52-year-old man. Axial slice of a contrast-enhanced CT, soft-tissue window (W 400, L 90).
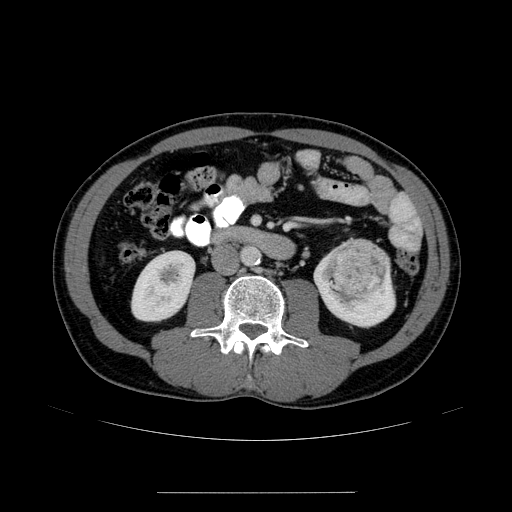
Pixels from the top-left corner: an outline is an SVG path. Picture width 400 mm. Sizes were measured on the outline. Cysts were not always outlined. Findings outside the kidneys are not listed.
- Right kidney: 66 × 43 mm, averaging 185 HU; outline M164 252L188 253L195 262V270L187 298L179 311L158 322L135 319L131 309L133 286L144 267Z
- Left kidney: averaging 185 HU; outline M341 244L334 253L332 274L337 289L350 299L369 298L378 291L390 272L396 306L389 318L370 327H360L342 321L327 310L313 278L316 266L325 253Z
- Left renal mass: 49 × 46 mm, averaging 140 HU; outline M349 239L369 240L387 252L390 259V272L384 277L378 291L366 299L347 297L337 288L334 279L335 253Z
The left renal mass proved to be clear cell RCC.